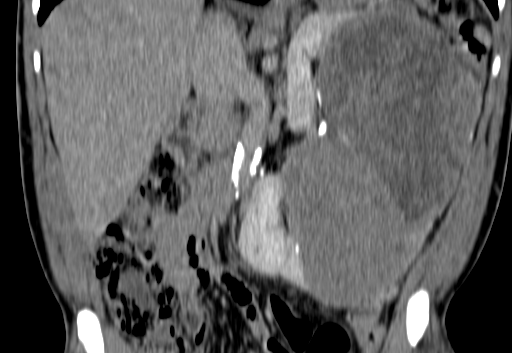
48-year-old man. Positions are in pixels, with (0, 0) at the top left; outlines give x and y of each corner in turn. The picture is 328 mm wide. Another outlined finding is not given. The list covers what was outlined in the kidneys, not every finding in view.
The picture shows the left kidney (part 1 of 2), 74 mm in long axis, averaging 120 HU; <outline>280 169 282 220 296 246 299 281 296 283 257 271 242 256 239 248 239 232 254 185 267 174</outline>. The left kidney (part 2 of 2) is seen (81 × 28 mm); <outline>312 12 327 12 333 15 334 22 324 35 317 50 317 62 312 64 311 70 328 128 323 133 295 133 287 124 284 61 291 36 305 17</outline>.
Coronal reformat of a contrast-enhanced CT (delayed phase), soft-tissue window (W 300, L 70).